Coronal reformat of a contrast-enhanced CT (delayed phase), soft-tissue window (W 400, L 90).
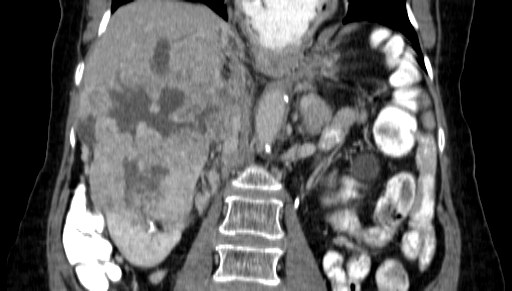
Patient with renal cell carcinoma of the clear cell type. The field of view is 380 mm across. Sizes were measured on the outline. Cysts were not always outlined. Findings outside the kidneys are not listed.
Right kidney: 5.9 × 3.7 cm, mean 175 HU. The picture shows a mass in the right kidney, 15.8 cm in long axis, mean 100 HU. Left kidney: 1.5 × 0.8 cm, averaging 105 HU. Left renal cyst: 2.6 cm in long axis, mean 15 HU.